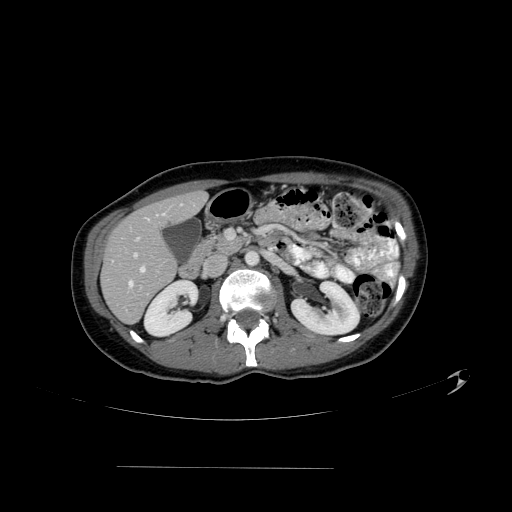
Picture 1: Axial slice of a venous-phase CT, soft-tissue window (W 400, L 90).
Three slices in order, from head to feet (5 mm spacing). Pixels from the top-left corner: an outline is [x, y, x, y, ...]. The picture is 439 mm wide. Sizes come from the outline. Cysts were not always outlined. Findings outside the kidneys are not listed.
- Right kidney: 5.9 × 3.8 cm; outline [177, 280, 194, 283, 198, 289, 198, 301, 193, 308, 190, 324, 163, 337, 153, 336, 145, 331, 144, 314, 158, 292]
- Left kidney: 6.1 × 4.6 cm; outline [324, 281, 337, 283, 351, 297, 359, 311, 359, 321, 351, 331, 334, 335, 311, 331, 292, 313, 290, 304, 295, 298, 303, 297, 311, 305, 327, 310, 330, 301, 319, 289, 319, 285]
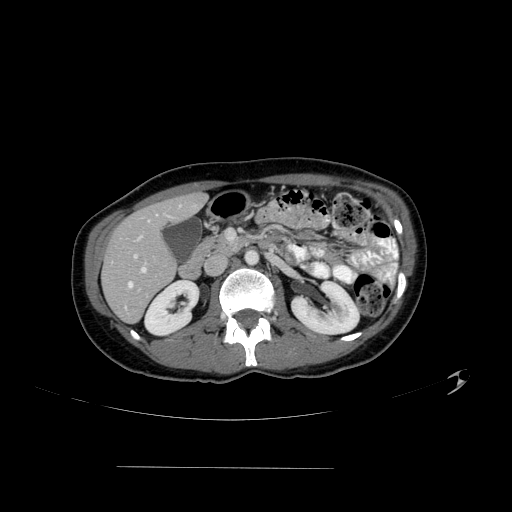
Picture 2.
- Right kidney: 5.9 × 3.6 cm; outline [178, 280, 196, 283, 199, 291, 198, 302, 192, 310, 191, 320, 188, 324, 162, 336, 147, 331, 144, 326, 145, 313, 161, 290]
- Left kidney: 6.1 × 4.5 cm; outline [325, 281, 338, 283, 352, 298, 359, 312, 359, 320, 350, 331, 327, 334, 313, 331, 294, 315, 290, 306, 293, 297, 302, 295, 317, 308, 325, 310, 330, 300, 319, 287]
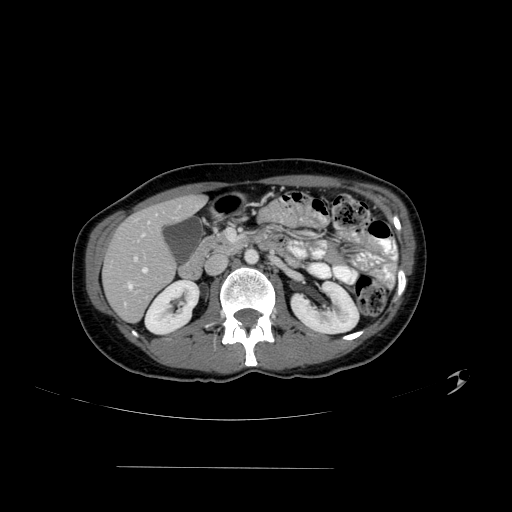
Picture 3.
- Right kidney: 5.8 × 3.6 cm; outline [179, 280, 195, 283, 199, 291, 198, 302, 187, 324, 164, 334, 155, 334, 145, 328, 146, 311, 160, 291]
- Left kidney: 6.2 cm in long axis, mean 200 HU; outline [325, 281, 337, 283, 351, 297, 359, 313, 359, 319, 349, 331, 337, 333, 315, 331, 294, 314, 290, 306, 290, 298, 293, 293, 299, 292, 311, 303, 324, 308, 329, 305, 331, 300, 320, 287]